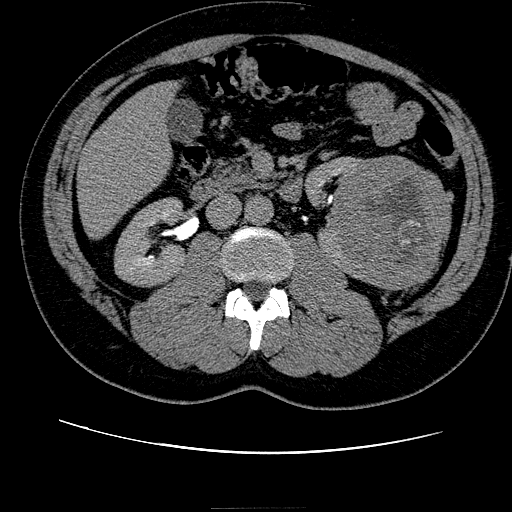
Picture 1: Contrast-enhanced CT (delayed phase), axial slice, soft-tissue window (W 300, L 70), mean of 5 thin slices.
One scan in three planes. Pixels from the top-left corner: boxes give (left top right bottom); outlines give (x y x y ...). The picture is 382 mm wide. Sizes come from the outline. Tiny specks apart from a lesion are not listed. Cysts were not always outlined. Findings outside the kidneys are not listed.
The right kidney is seen (73 × 52 mm, averaging 90 HU); outline (168 197 178 199 185 214 181 228 183 240 177 241 172 236 160 236 147 252 158 255 161 251 159 246 164 239 180 244 184 248 185 258 179 272 167 281 151 286 132 284 122 279 115 271 114 255 122 231 147 205). The left kidney (part 1 of 2) is seen; outline (325 226 321 233 322 236 321 246 323 248 326 250 328 256 325 252 323 251 320 245 318 237 318 232 319 230). The left kidney (part 2 of 2) is seen (about 80 HU); outline (349 156 358 158 325 187 328 193 333 193 331 204 320 209 313 206 305 188 308 173 317 166 334 158). Mass in the left kidney: 106 × 104 mm, averaging 55 HU; outline (388 155 404 157 435 174 444 190 452 195 450 228 447 239 439 251 437 269 415 289 411 287 407 290 388 291 356 278 332 261 322 246 322 232 326 226 326 216 332 205 333 194 338 186 336 182 344 170 359 159).
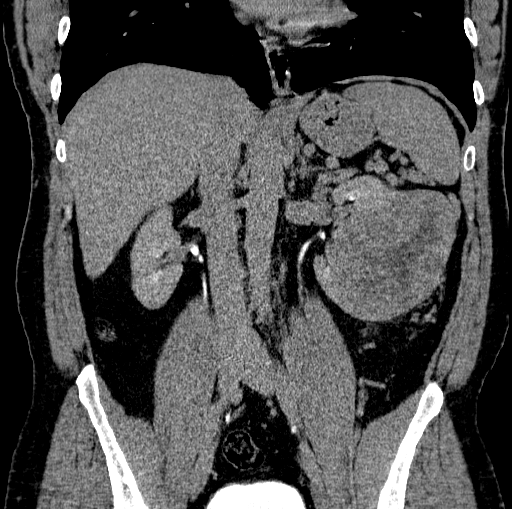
Picture 2: Delayed-phase CT, coronal reformat, soft-tissue window (W 300, L 70).
The right kidney is seen (78 × 40 mm, averaging 85 HU); outline (169 207 173 226 180 233 185 248 182 273 165 304 149 309 138 301 132 289 131 250 139 229 150 214 160 208). The picture shows the left kidney (part 1 of 3), outline (325 249 329 297 316 278 313 265 315 255 324 254). The picture shows the left kidney (part 2 of 3), 8 × 8 mm; box (317 229 326 239). Left kidney (part 3 of 3): outline (372 175 390 188 372 202 357 205 353 212 333 227 332 223 317 223 321 205 331 190 353 177). Mass in the left kidney: 116 × 87 mm, about 55 HU; outline (392 188 405 191 426 189 441 193 458 210 459 215 456 221 455 237 440 275 440 282 431 294 391 321 367 321 344 312 331 298 327 273 326 245 330 241 335 225 348 216 357 205 372 203).
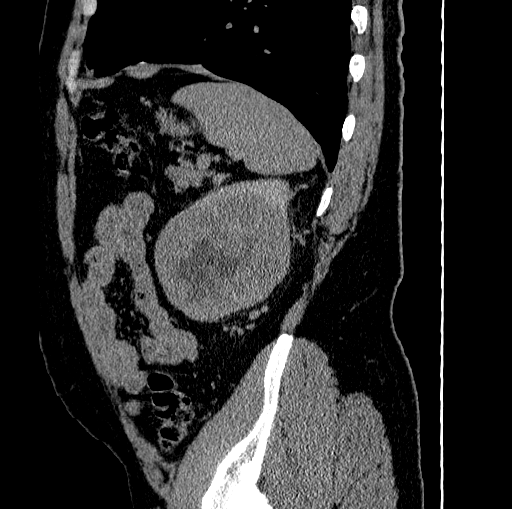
Picture 3: Delayed-phase CT, sagittal reformat, soft-tissue window (W 300, L 70).
A mass in the left kidney is seen (110 × 90 mm, averaging 50 HU); outline (224 187 257 193 275 204 289 219 291 256 287 273 270 294 255 305 231 313 218 321 190 318 170 303 159 281 154 257 158 235 169 219 211 190). The left kidney is seen (averaging 90 HU); outline (274 178 284 180 289 184 290 190 286 213 257 192 226 185 246 180).
In three dimensions the mass in the left kidney is 107 × 104 mm across and 106 mm from top to bottom, with a volume near 510 mL. Pathologic stage pT2, which fits its size.
Tissue diagnosis of the mass in the left kidney: clear cell RCC.